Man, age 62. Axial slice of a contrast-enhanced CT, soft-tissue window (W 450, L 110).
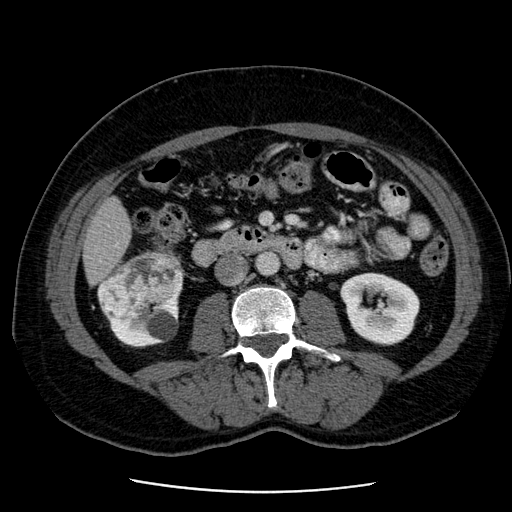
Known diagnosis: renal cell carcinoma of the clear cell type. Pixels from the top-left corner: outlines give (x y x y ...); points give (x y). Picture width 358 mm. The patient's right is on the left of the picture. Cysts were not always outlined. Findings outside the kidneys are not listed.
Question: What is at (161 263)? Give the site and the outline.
Answer: Tumor in the right kidney, 6.5 cm in long axis, mean 150 HU; outline (146 251 171 253 178 257 182 269 182 280 173 297 162 303 151 304 137 314 122 318 107 318 103 313 96 292 98 285 118 265).
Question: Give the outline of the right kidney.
Answer: Outline (182 282 178 298 178 322 172 313 159 308 153 312 145 325 151 337 166 341 143 348 134 348 120 343 115 338 106 317 122 319 137 314 151 305 162 303 173 297).
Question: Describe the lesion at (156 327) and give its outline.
Answer: Cyst in the lower pole of the right kidney, 2.3 cm in long axis, averaging 15 HU; outline (159 309 163 309 171 313 177 322 177 329 175 335 172 339 168 340 162 340 152 337 149 335 146 327 148 320 153 313).
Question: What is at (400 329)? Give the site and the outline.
Answer: Left kidney, 5.9 × 4.8 cm; outline (373 272 410 286 419 303 410 335 393 344 380 344 356 334 341 296 341 287 345 280 361 273).